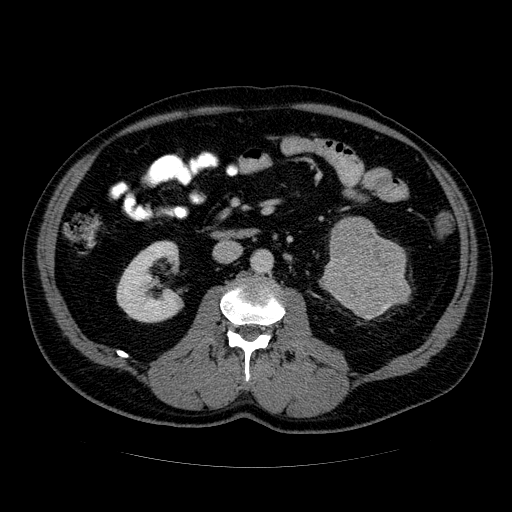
Picture 1: Axial slice of a contrast-enhanced CT (venous phase), soft-tissue window (W 400, L 90).
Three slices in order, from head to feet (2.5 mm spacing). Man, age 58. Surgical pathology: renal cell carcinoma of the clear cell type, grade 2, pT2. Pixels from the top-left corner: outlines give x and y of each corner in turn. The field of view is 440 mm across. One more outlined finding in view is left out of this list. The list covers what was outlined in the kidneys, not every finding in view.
The right kidney is seen (75 mm in long axis, averaging 155 HU); <outline>160 241 172 242 178 251 178 270 176 273 171 272 170 264 163 259 154 264 151 274 161 285 151 291 156 298 163 287 176 292 183 303 181 310 171 318 153 323 130 318 116 299 120 277 128 264 149 245</outline>. The picture shows a tumor in the left kidney, 94 × 73 mm, averaging 105 HU; <outline>345 216 365 217 373 223 378 235 405 249 407 260 404 276 411 290 408 303 393 306 378 316 366 319 340 305 319 286 319 279 330 259 330 231 334 223</outline>.
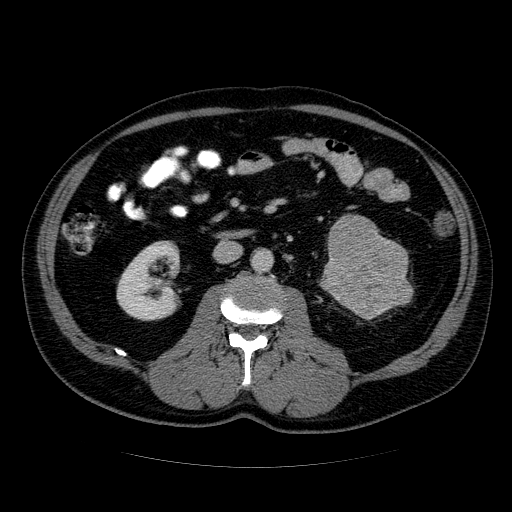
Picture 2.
The picture shows the right kidney, 74 × 57 mm; <outline>169 241 176 246 179 255 179 270 170 285 181 305 165 318 148 321 134 318 118 304 116 290 120 276 127 264 149 244</outline>. The picture shows a tumor in the left kidney, 96 × 75 mm, averaging 105 HU; <outline>348 213 365 216 374 222 381 236 393 240 408 251 406 276 414 289 409 304 397 305 376 317 365 319 340 305 319 285 319 279 329 258 327 236 340 216</outline>.
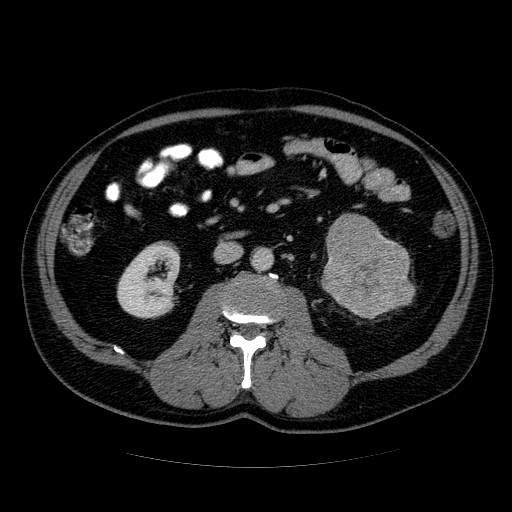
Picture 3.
The picture shows the right kidney, 70 mm in long axis, averaging 155 HU; <outline>161 242 171 244 179 256 179 270 173 286 175 301 171 311 154 318 139 318 128 313 121 307 117 297 117 285 121 274 134 257 148 245</outline>. The picture shows a tumor in the left kidney, 98 × 76 mm, about 105 HU; <outline>347 212 366 216 375 223 383 236 401 244 408 251 411 260 408 278 415 287 414 298 410 305 374 318 363 318 339 305 321 288 319 282 328 258 326 234 341 214</outline>.